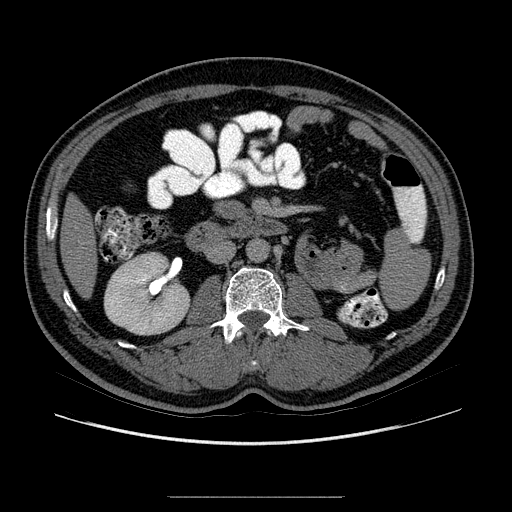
Axial slice of a contrast-enhanced CT (delayed phase), soft-tissue window (W 450, L 110), mean of 5 thin slices.
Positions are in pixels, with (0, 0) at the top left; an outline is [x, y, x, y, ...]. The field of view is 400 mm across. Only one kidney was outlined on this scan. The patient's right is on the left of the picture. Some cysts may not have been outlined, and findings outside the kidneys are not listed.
The picture shows the right kidney, 68 × 64 mm, about 180 HU; outline [157, 252, 166, 257, 171, 274, 177, 276, 188, 292, 189, 304, 180, 323, 157, 334, 139, 335, 109, 321, 104, 308, 104, 297, 110, 277, 120, 265, 137, 255].